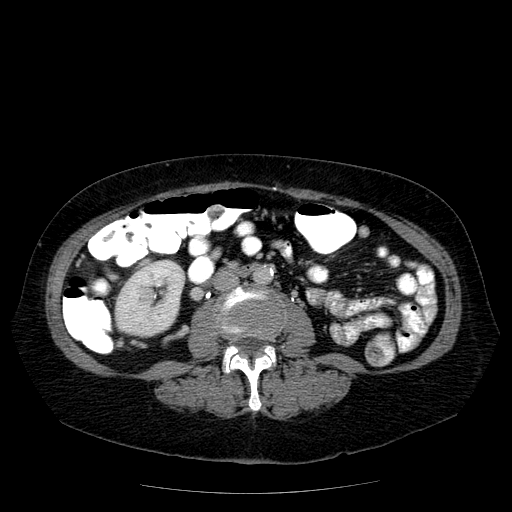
Picture 1: Delayed-phase CT, axial slice, soft-tissue window (W 400, L 90).
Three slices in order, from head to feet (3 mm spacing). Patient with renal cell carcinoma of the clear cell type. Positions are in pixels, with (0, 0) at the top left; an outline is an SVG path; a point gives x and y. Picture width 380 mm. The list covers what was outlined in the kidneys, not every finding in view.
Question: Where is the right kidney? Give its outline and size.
Answer: Outline M168 260L179 264L184 272L185 281L178 314L169 328L145 338L118 330L114 307L125 280L134 272L156 261Z, 67 × 48 mm, about 175 HU.
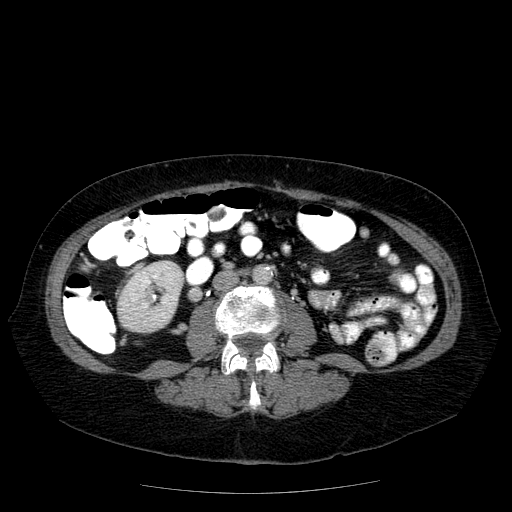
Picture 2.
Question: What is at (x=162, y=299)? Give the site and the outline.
Answer: Right kidney, 63 mm in long axis, mean 175 HU; outline M157 261L177 264L183 272L184 282L171 321L164 327L148 333L122 328L117 317L116 305L128 278Z.
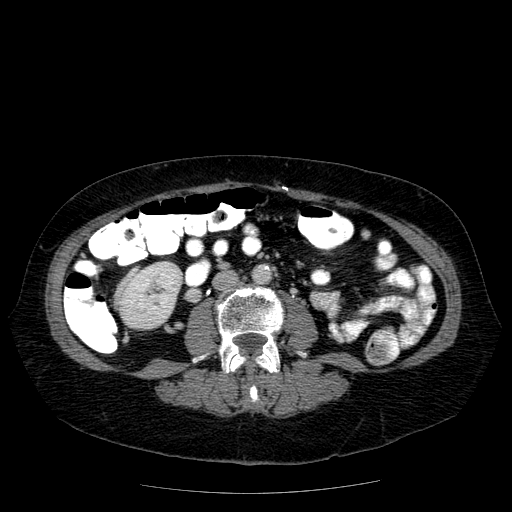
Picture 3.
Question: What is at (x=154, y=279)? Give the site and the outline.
Answer: Right kidney, 59 × 41 mm, averaging 180 HU; outline M156 262L176 264L182 273V284L167 321L151 329H135L124 325L119 314V301L130 278L141 268Z.